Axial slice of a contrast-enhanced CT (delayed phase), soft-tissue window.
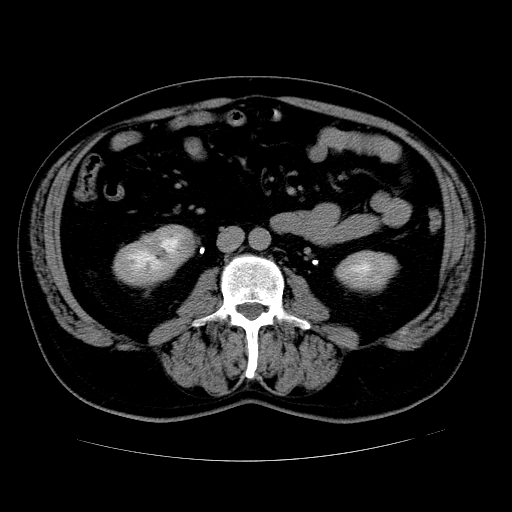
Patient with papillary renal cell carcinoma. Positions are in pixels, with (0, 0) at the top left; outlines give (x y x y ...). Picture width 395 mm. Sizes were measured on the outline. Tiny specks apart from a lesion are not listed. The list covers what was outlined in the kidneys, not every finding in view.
[{"finding": "right kidney", "details": "7.0 × 4.0 cm", "outline": "(170 224 192 229 192 234 179 240 177 249 192 256 169 279 146 289 132 287 116 279 112 267 117 252 124 245 144 233)"}, {"finding": "region outlined for the mass in the lower pole of the right kidney", "outline": "(193 234 198 237 199 243 192 254 184 253 178 250 179 240)"}, {"finding": "left kidney", "details": "5.2 × 3.4 cm", "outline": "(363 250 389 254 396 258 400 267 386 287 376 293 348 290 335 278 335 267 347 256)"}]